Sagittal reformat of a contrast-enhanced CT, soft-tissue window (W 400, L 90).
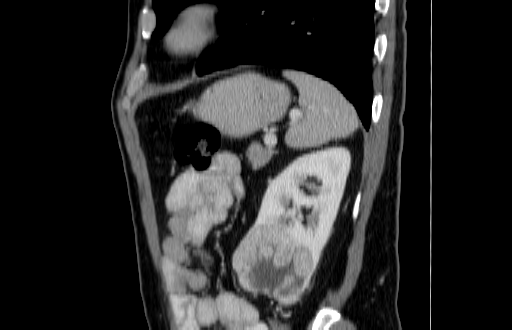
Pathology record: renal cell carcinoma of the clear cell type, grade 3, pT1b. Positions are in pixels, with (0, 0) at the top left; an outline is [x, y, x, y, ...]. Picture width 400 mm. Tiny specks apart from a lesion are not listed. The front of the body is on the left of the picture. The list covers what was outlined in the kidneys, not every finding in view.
FINDINGS:
1. Tumor in the left kidney: 70 × 61 mm, about 105 HU; outline [255, 224, 280, 224, 289, 228, 293, 237, 310, 250, 317, 263, 308, 287, 296, 303, 278, 303, 265, 294, 251, 294, 238, 284, 231, 264, 232, 254].
2. The picture shows the left kidney, outline [338, 144, 349, 151, 350, 166, 332, 230, 318, 264, 310, 250, 293, 236, 289, 228, 280, 223, 254, 222, 269, 180, 302, 154].